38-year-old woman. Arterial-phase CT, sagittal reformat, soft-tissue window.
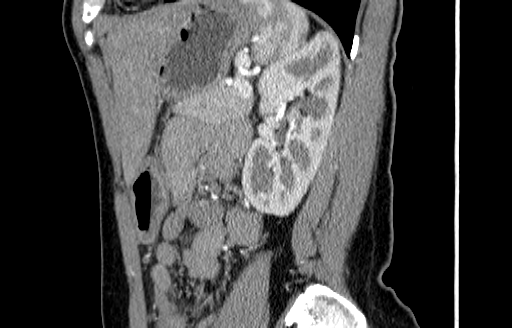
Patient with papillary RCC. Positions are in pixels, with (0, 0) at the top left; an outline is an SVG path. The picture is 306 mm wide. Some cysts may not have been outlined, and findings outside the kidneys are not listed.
Left kidney: 11.7 cm in long axis; outline M329 31L339 44L340 79L333 124L319 166L293 212L283 216L258 212L247 200L242 186V170L253 140L259 137L263 123L258 109V82L263 71L271 63L299 49L317 33Z.